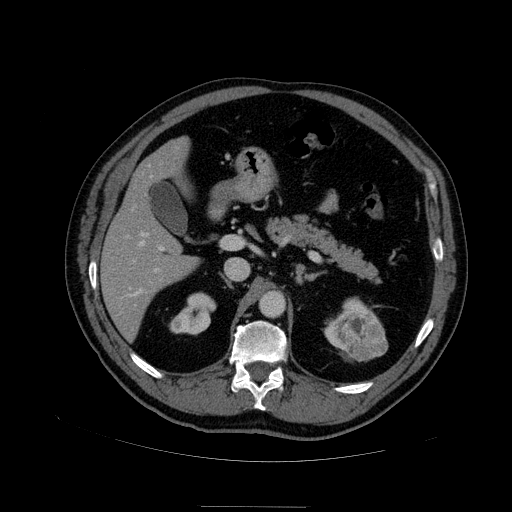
Picture 1: Axial slice of a contrast-enhanced CT, soft-tissue window (W 450, L 110).
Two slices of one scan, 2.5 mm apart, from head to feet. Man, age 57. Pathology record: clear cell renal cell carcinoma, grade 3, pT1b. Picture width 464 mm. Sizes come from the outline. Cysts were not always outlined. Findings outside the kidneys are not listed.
Right kidney: 4.8 × 3.3 cm, mean 140 HU. The left kidney is seen (mean 135 HU). The picture shows a mass in the upper pole of the left kidney, 4.9 × 4.5 cm, mean 105 HU.
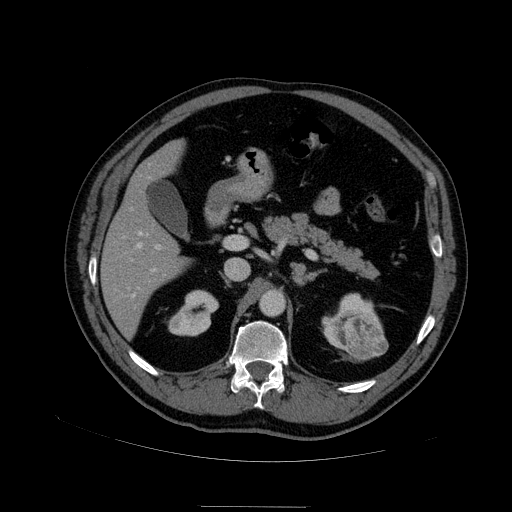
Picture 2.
Right kidney: 5.2 cm in long axis, mean 140 HU. The picture shows the left kidney, mean 145 HU. The picture shows a mass in the upper pole of the left kidney, 4.8 × 4.3 cm, mean 110 HU.